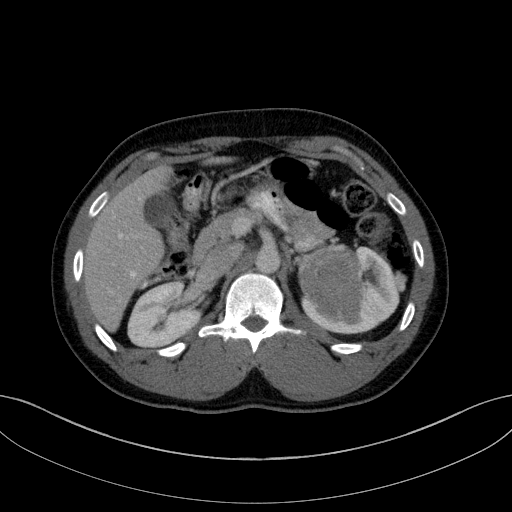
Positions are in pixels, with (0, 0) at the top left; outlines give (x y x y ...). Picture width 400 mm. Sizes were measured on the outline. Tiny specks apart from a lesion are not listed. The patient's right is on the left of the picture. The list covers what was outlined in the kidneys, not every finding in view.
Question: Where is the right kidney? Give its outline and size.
Answer: Outline (181 282 188 305 201 309 198 322 169 344 158 347 134 345 127 330 136 300 158 285), 6.1 cm in long axis.
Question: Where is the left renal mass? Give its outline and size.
Answer: Outline (328 247 355 252 360 268 361 297 355 311 343 314 325 311 303 295 300 282 301 267 312 252), 5.7 × 5.2 cm.
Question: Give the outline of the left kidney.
Answer: Outline (359 247 367 247 389 262 395 276 398 302 394 313 371 329 358 333 334 332 314 323 302 308 302 294 325 312 343 315 357 309 362 298 360 263 353 251).
The left renal mass proved to be chromophobe RCC.
Axial slice of a contrast-enhanced CT (venous phase), soft-tissue window (W 450, L 110), mean of 3 thin slices.